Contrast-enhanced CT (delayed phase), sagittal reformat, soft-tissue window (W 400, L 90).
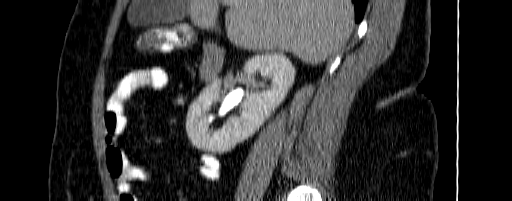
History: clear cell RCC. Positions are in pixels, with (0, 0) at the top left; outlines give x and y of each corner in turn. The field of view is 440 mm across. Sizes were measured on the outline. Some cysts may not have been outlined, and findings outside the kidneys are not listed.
The picture shows the right kidney, <outline>267 52 283 53 294 67 294 80 271 116 252 136 238 143 231 150 213 153 199 150 189 139 186 118 189 104 216 76 222 78 237 74 253 55</outline>.